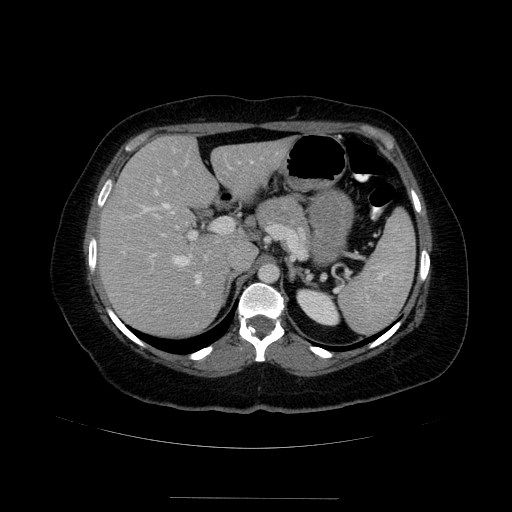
Picture 1: Axial slice of a contrast-enhanced CT, soft-tissue window (W 450, L 110).
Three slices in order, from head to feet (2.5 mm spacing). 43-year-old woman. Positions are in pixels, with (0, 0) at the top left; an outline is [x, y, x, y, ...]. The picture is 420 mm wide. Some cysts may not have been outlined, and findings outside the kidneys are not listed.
The left kidney is seen (4.3 cm in long axis); outline [305, 288, 321, 291, 331, 295, 336, 305, 339, 316, 339, 321, 336, 325, 322, 325, 315, 322, 305, 314, 297, 302, 296, 294, 297, 290].
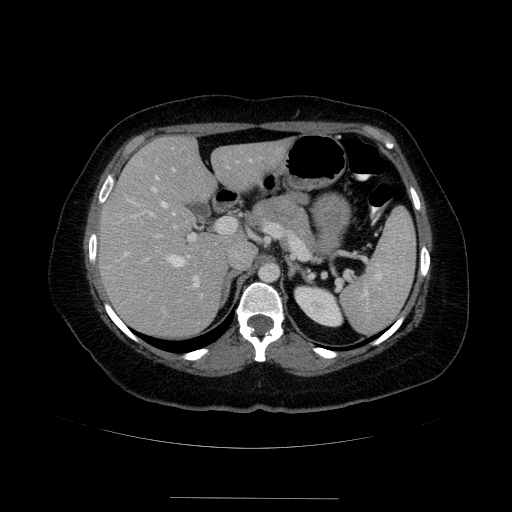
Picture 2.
Left kidney: 4.9 × 2.8 cm; outline [303, 284, 329, 290, 336, 297, 343, 316, 343, 322, 340, 325, 328, 326, 314, 322, 296, 304, 294, 299, 294, 288].
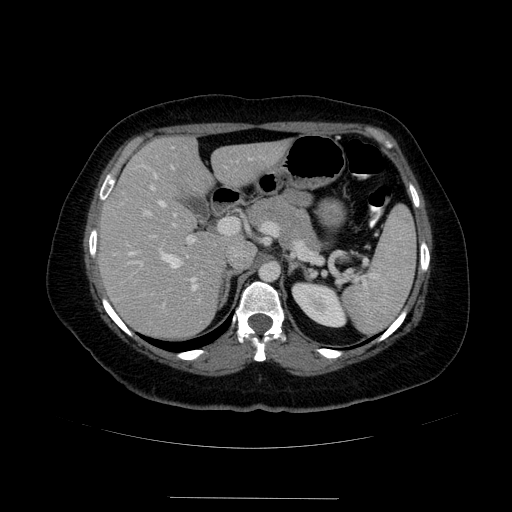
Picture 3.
The picture shows the left kidney, 5.4 cm in long axis; outline [294, 283, 321, 283, 334, 289, 346, 315, 346, 324, 333, 327, 321, 325, 310, 318, 294, 300, 292, 288].